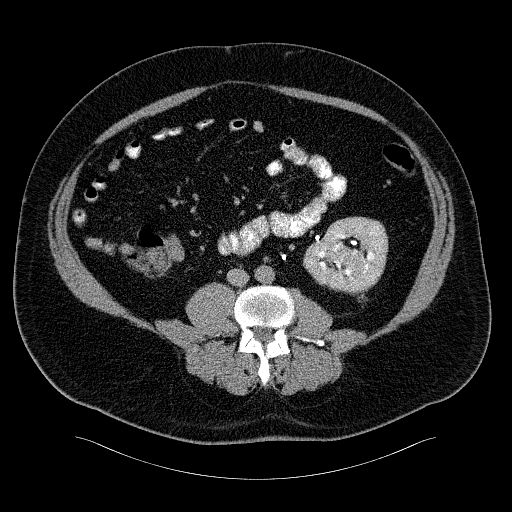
Picture 1: Axial slice of a contrast-enhanced CT, soft-tissue window (W 350, L 50).
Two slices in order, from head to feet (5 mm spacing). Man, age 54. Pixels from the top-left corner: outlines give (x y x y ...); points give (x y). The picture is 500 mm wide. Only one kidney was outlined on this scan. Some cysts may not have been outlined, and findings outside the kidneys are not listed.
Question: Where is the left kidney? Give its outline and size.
Answer: Outline (347 217 365 217 379 221 387 238 388 247 382 273 375 284 361 292 345 292 320 284 303 265 307 247 322 238 330 224), 8.8 × 7.4 cm, averaging 115 HU.
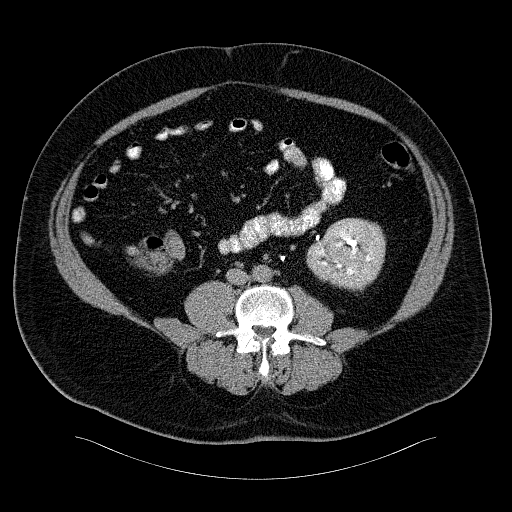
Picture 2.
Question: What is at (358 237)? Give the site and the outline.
Answer: Left kidney, 8.2 × 7.1 cm, averaging 120 HU; outline (348 217 378 224 385 237 384 260 379 273 362 289 347 289 323 281 307 265 307 252 310 245 322 238 330 225).